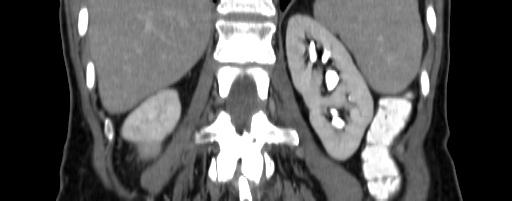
Coronal reformat of a contrast-enhanced CT, soft-tissue window (W 450, L 110).
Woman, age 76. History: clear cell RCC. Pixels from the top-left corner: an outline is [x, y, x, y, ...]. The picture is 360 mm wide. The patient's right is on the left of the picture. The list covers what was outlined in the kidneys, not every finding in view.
The picture shows the outer part of the right renal mass, 20 × 14 mm; outline [145, 141, 159, 141, 161, 149, 156, 157, 146, 161, 138, 159, 136, 145]. The right kidney is seen (51 × 32 mm, mean 195 HU); outline [175, 88, 178, 93, 180, 117, 162, 144, 158, 140, 145, 140, 135, 146, 120, 136, 120, 127, 132, 109, 160, 90]. The picture shows the left kidney, 109 mm in long axis, mean 200 HU; outline [296, 13, 311, 17, 345, 47, 372, 98, 373, 109, 356, 149, 346, 159, 336, 159, 327, 153, 310, 123, 304, 100, 292, 80, 286, 55, 286, 31, 290, 17].